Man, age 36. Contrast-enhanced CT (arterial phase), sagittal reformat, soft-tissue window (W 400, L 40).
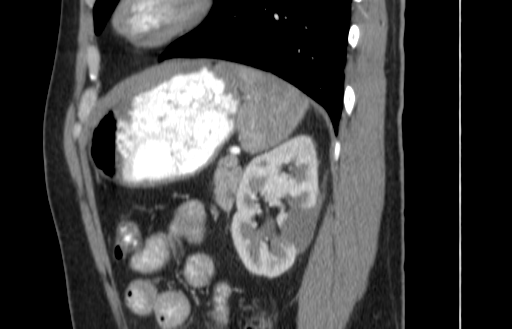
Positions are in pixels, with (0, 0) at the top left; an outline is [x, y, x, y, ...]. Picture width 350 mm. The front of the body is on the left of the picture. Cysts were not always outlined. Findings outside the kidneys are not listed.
The picture shows the left kidney, 10.2 × 5.6 cm; outline [304, 135, 312, 139, 318, 162, 318, 191, 314, 215, 292, 215, 284, 222, 283, 237, 297, 252, 291, 268, 276, 277, 254, 274, 240, 258, 231, 234, 231, 222, 237, 210, 236, 195, 242, 174, 250, 161, 293, 137].